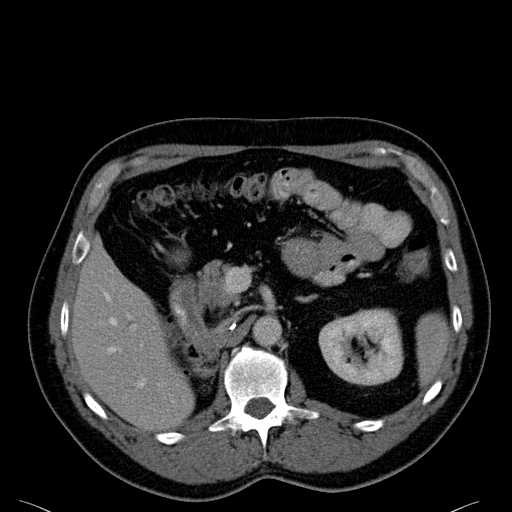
Picture 1: Axial slice of a contrast-enhanced CT (venous phase), soft-tissue window (W 450, L 110).
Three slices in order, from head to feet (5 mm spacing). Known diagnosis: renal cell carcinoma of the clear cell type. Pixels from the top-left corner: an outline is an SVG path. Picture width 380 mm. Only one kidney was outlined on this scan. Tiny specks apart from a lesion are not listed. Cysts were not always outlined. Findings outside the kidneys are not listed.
FINDINGS: Left kidney: 68 mm in long axis, mean 150 HU; outline M362 309H388L394 313L401 335L403 360L399 374L375 385L351 383L336 375L327 367L318 345L320 328L335 318Z.
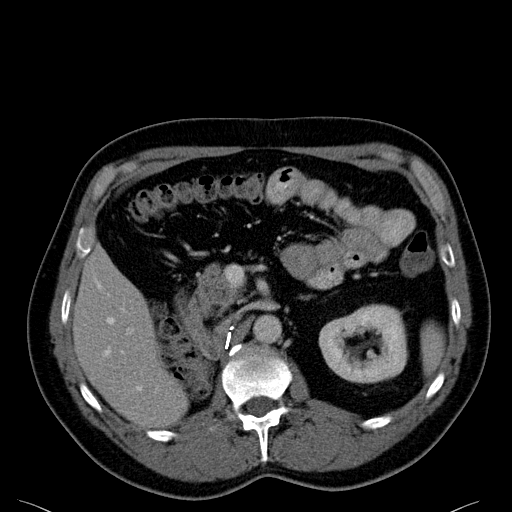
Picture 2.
FINDINGS: Left kidney: 69 mm in long axis, mean 150 HU; outline M365 305L392 306L401 313L406 333L407 357L403 370L391 378L372 383L349 381L333 373L326 364L318 345L320 328L327 322Z.
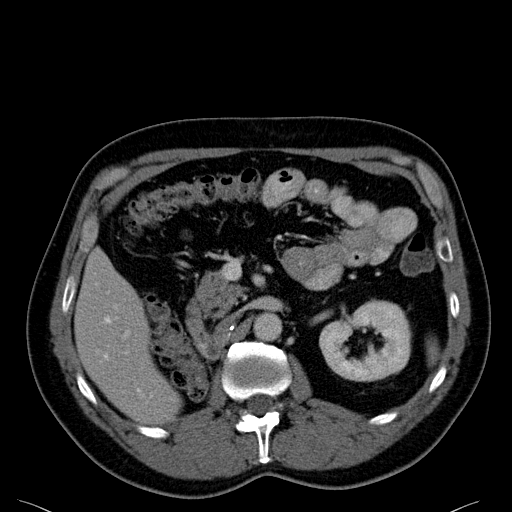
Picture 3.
FINDINGS: The left kidney is seen (70 × 59 mm, averaging 160 HU); outline M370 300H382L399 305L410 331L409 357L400 372L373 381H356L330 370L318 344L319 334L326 323L345 314H351Z.